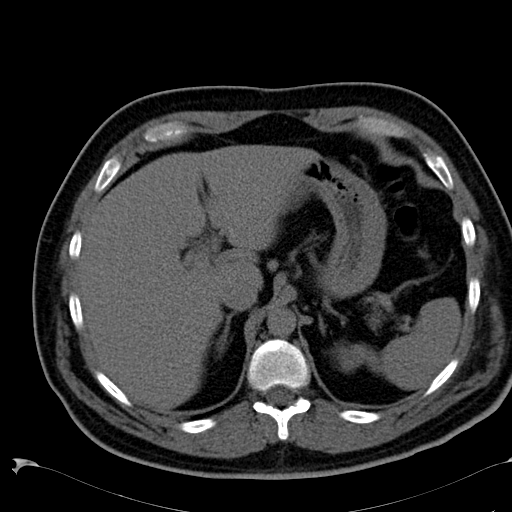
Picture 1: Axial slice of a delayed-phase CT, soft-tissue window (W 450, L 110).
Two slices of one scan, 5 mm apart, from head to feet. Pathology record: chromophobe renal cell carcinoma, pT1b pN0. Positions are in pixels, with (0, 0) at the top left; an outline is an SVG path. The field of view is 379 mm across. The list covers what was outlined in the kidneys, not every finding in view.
FINDINGS: The picture shows the edge of the tumor in the upper pole of the left kidney, 25 × 22 mm; outline M344 342L361 349L362 360L354 370L345 372L339 368L337 361L330 353L336 343Z.
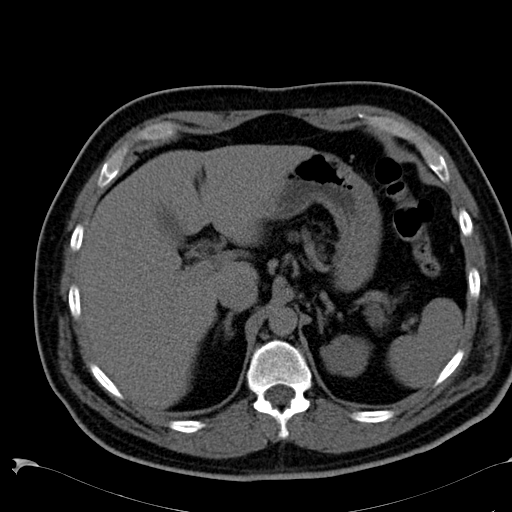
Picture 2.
FINDINGS: A tumor in the upper pole of the left kidney is seen (38 × 32 mm, averaging 35 HU); outline M343 334L363 338L370 346L367 363L363 372L355 376H346L329 372L320 354V349L334 337Z.